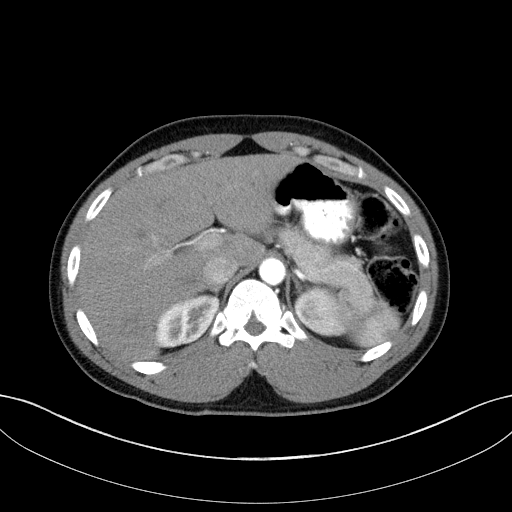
Picture 1: Contrast-enhanced CT (arterial phase), axial slice, soft-tissue window.
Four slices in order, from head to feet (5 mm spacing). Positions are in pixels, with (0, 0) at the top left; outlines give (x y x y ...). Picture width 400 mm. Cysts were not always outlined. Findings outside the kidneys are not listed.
FINDINGS:
1. Right kidney: 59 × 33 mm; outline (201 295 217 298 217 311 201 337 175 347 158 345 157 323 167 309 178 302).
2. The left kidney is seen (46 × 35 mm); outline (313 286 327 287 336 293 337 312 346 327 344 333 333 336 323 335 301 323 295 311 295 302 301 292).
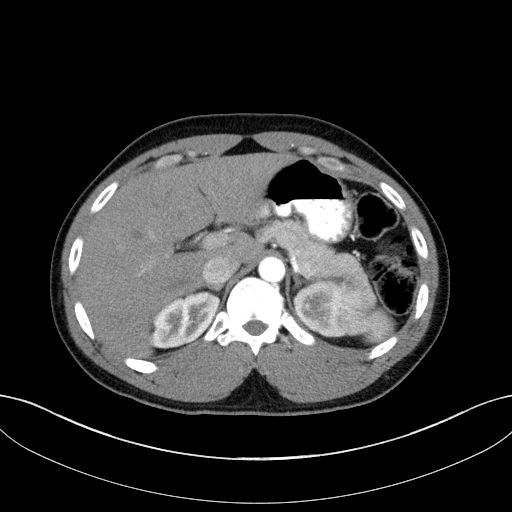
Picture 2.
FINDINGS:
1. The picture shows the right kidney, 63 mm in long axis; outline (200 292 211 293 219 299 211 322 197 339 178 347 153 345 151 340 154 319 164 305).
2. The left kidney is seen (61 × 45 mm); outline (316 281 344 283 361 301 366 320 365 329 355 335 324 336 301 322 295 310 294 298 301 288).
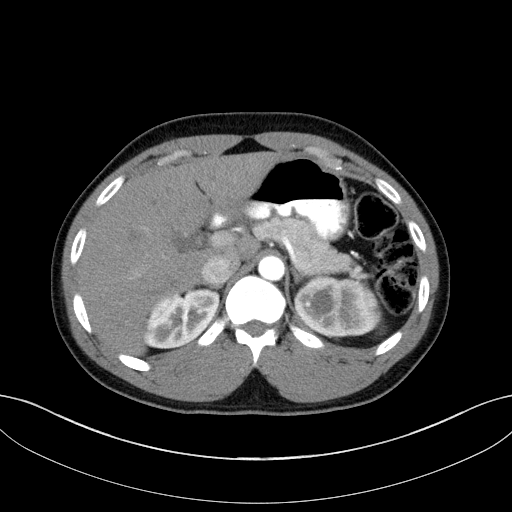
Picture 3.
FINDINGS:
1. The picture shows the right kidney, 69 × 40 mm; outline (195 289 207 289 218 293 219 301 214 316 194 339 179 347 151 347 145 342 147 321 158 301 176 294 183 296).
2. The picture shows the left kidney, 70 × 52 mm; outline (359 271 366 276 362 280 374 293 381 313 378 323 364 334 328 337 302 322 294 299 301 285 311 278 344 278).
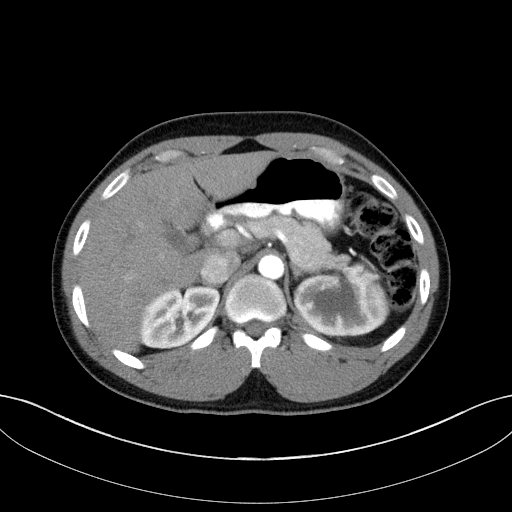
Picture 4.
FINDINGS:
1. Right kidney: 72 × 43 mm; outline (195 286 209 287 218 291 219 299 211 320 192 340 177 347 149 347 142 344 140 334 142 317 146 306 158 296 174 289 182 293).
2. Left kidney: 76 × 60 mm; outline (358 262 370 264 390 302 384 323 364 334 330 336 305 322 294 301 294 292 302 279 310 276 338 274).